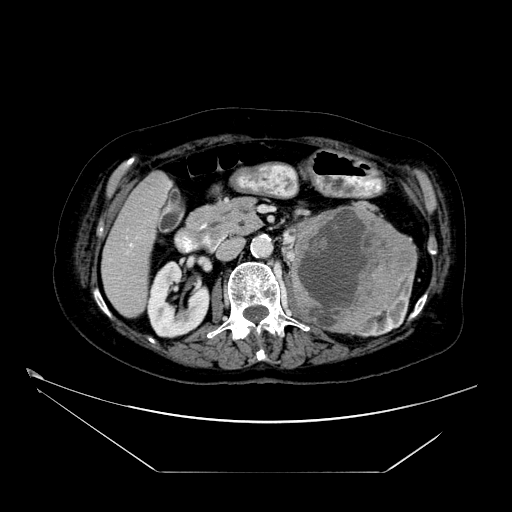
Contrast-enhanced CT, axial slice, soft-tissue window.
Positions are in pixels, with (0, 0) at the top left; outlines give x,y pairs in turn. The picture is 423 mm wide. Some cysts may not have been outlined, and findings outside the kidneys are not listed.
[{"finding": "right kidney", "details": "64 × 50 mm", "outline": "(173,261,182,272,182,280,177,284,177,290,171,291,167,297,176,311,187,306,192,288,183,291,187,280,198,282,205,286,209,299,207,310,197,327,181,335,166,337,157,334,153,330,147,307,157,272,166,263)"}, {"finding": "region outlined for the mass in the left kidney", "outline": "(357,202,364,203,370,211,408,236,417,253,410,286,403,289,394,307,375,319,371,328,362,335,322,329,299,319,295,309,289,271,301,222,320,212)"}, {"finding": "left kidney", "outline": "(410,286,408,309,403,321,398,327,379,335,364,336,364,334,373,326,375,319,394,307,403,289)"}]
Pathology of the mass in the left kidney: clear cell RCC.